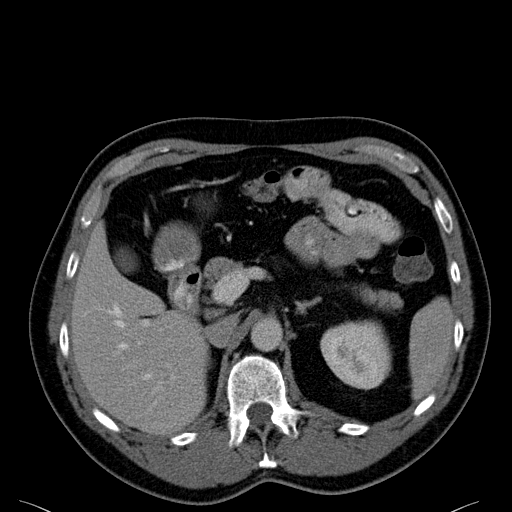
Picture 1: Axial slice of a contrast-enhanced CT (venous phase), soft-tissue window (W 450, L 110).
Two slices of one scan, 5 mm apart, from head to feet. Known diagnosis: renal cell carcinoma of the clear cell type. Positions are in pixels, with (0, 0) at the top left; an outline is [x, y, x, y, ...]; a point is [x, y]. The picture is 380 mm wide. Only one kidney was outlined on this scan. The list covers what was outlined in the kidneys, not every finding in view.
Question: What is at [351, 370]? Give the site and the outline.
Answer: Left kidney, 58 × 52 mm, about 150 HU; outline [372, 319, 378, 321, 384, 329, 391, 351, 391, 368, 388, 377, 377, 387, 369, 389, 357, 388, 342, 382, 328, 368, 320, 351, 321, 336, 326, 328, 346, 321].
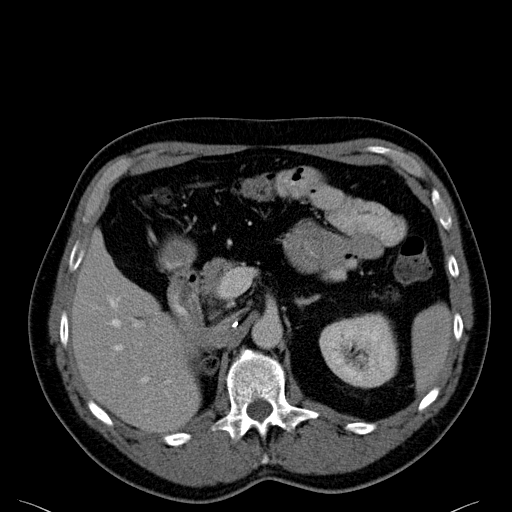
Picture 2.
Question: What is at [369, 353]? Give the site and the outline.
Answer: Left kidney, 64 mm in long axis, mean 150 HU; outline [366, 313, 379, 313, 386, 316, 396, 343, 397, 368, 395, 374, 384, 383, 369, 388, 351, 385, 335, 376, 327, 366, 318, 343, 324, 326].